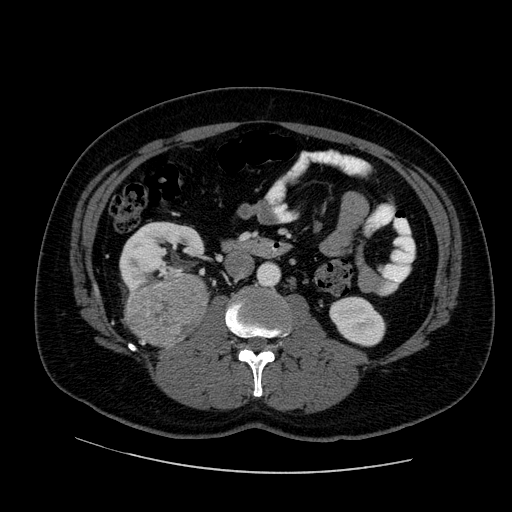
Picture 1: Contrast-enhanced CT, axial slice, soft-tissue window (W 450, L 110).
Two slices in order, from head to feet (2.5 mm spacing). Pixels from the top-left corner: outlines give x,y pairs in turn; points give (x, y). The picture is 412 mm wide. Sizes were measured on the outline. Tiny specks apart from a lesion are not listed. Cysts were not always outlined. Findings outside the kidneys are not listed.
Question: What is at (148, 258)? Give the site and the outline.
Answer: Right kidney, 75 × 56 mm; outline (159,221,192,227,198,231,204,247,203,259,183,253,184,246,180,243,176,250,181,258,198,261,191,268,194,274,182,272,148,282,129,294,118,264,123,246,131,235,145,224).
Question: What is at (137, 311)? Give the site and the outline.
Answer: Region outlined for the tumor in the right kidney; outline (182,273,200,278,209,292,205,313,198,327,171,347,159,347,132,334,123,322,127,299,139,287).
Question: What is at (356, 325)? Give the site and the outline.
Answer: Left kidney, 48 mm in long axis; outline (346,297,364,298,377,310,384,323,384,333,380,341,365,346,341,335,330,317,331,305).
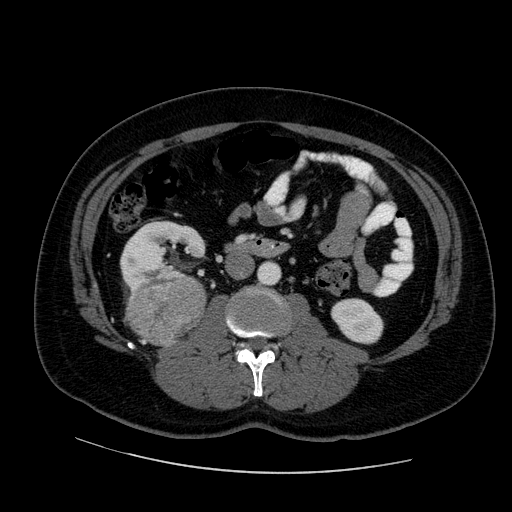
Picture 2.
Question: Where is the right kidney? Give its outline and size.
Answer: Outline (165,220,193,227,205,245,203,259,186,254,185,246,179,243,176,250,183,261,198,261,190,272,186,272,194,277,179,275,150,282,130,295,122,279,119,260,127,240,139,227,153,221), 75 × 60 mm.
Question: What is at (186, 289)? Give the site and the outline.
Answer: Region outlined for the tumor in the right kidney; outline (179,276,197,279,207,294,203,314,197,326,171,346,159,346,147,342,124,322,127,301,138,288).
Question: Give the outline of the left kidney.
Answer: Outline (348,298,362,299,369,304,380,316,383,325,382,332,377,341,366,344,351,340,344,335,331,316,331,310,337,302), 46 × 32 mm.
The tumor in the right kidney proved to be clear cell RCC.